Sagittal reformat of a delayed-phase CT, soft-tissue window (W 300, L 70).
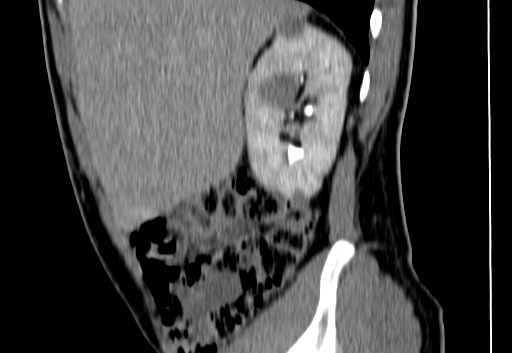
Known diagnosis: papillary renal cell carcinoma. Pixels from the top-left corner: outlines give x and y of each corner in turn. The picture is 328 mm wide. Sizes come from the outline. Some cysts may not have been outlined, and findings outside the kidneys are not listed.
- Right kidney: 115 × 66 mm, mean 125 HU; <outline>306 20 340 40 350 54 351 73 347 90 347 104 345 106 335 159 322 180 319 191 309 198 302 189 295 187 289 198 284 198 281 195 268 192 256 183 250 172 243 97 250 72 262 52 271 43 276 30 278 29 280 35 287 40 297 39 303 35 304 21</outline>